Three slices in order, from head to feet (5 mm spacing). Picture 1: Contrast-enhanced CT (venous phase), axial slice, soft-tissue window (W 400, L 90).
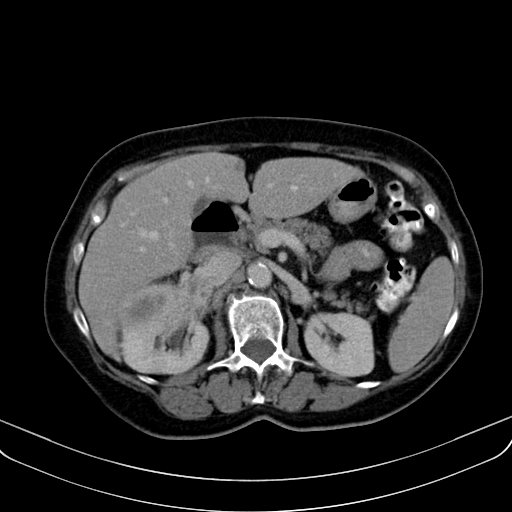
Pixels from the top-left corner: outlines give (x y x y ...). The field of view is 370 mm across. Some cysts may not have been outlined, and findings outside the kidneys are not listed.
FINDINGS:
1. The picture shows the edge of the right renal mass, 6.8 cm in long axis; outline (186 278 192 278 197 284 197 296 201 295 207 297 200 314 180 327 163 329 153 321 131 325 121 333 119 319 123 306 140 288 163 281 179 283).
2. The picture shows the right kidney, 6.6 × 4.0 cm; outline (200 315 209 331 208 346 202 358 182 373 139 373 122 357 121 334 131 326 154 322 160 328 173 330).
3. Left kidney: 5.9 × 4.6 cm, averaging 140 HU; outline (322 312 346 312 366 320 371 327 374 363 371 371 359 376 340 376 314 360 304 338 305 327 310 317).
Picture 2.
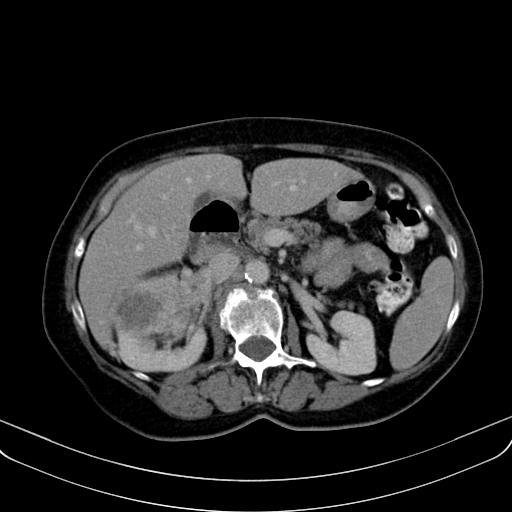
FINDINGS:
1. A right renal mass is seen (7.6 × 4.8 cm, about 85 HU); outline (187 269 197 272 207 283 210 299 202 320 188 326 180 336 156 331 138 335 116 332 110 320 109 309 112 300 125 283 167 271 179 273).
2. The right kidney is seen (6.6 cm in long axis); outline (202 321 206 331 206 345 199 359 179 371 142 372 122 362 118 352 117 332 138 336 156 332 180 337 188 326).
3. The left kidney is seen (5.5 cm in long axis, averaging 145 HU); outline (340 310 346 310 363 315 373 326 375 367 371 372 356 375 331 371 310 353 306 343 307 335 313 331 315 326 321 324 328 341 337 346 340 338 329 323 332 314).
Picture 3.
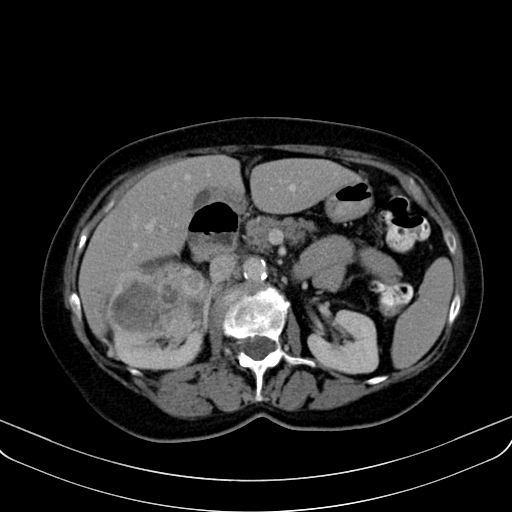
FINDINGS:
1. A right renal mass is seen (8.1 × 6.0 cm, about 85 HU); outline (172 259 199 271 206 277 211 295 206 316 201 325 181 339 177 340 158 336 148 337 138 343 125 334 113 338 104 318 107 296 118 273 162 264).
2. Right kidney: 6.6 × 2.4 cm, averaging 130 HU; outline (201 325 204 331 201 349 195 358 175 368 142 369 131 366 119 359 114 345 114 338 120 335 128 336 139 344 148 338 158 337 181 340).
3. The left kidney is seen (5.5 × 4.5 cm, averaging 140 HU); outline (340 310 361 313 374 324 378 363 371 372 354 374 324 366 310 351 308 336 321 327 326 340 340 342 339 334 331 325 335 314).
IMPRESSION: Pathology of the right renal mass: clear cell renal cell carcinoma.